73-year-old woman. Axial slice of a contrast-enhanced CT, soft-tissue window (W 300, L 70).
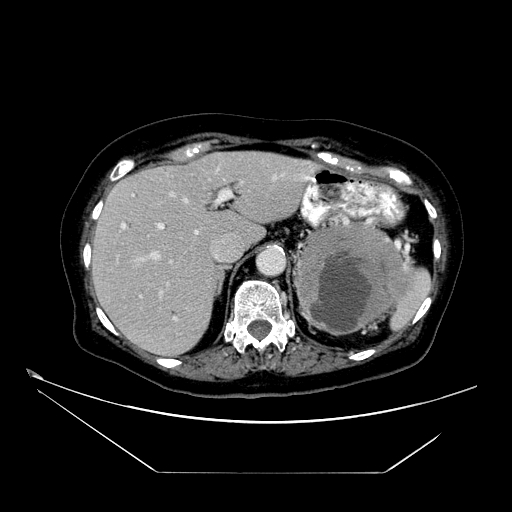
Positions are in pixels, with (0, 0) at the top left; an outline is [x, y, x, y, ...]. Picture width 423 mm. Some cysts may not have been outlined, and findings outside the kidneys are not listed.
FINDINGS: The region outlined for the tumor in the left kidney is seen; outline [334, 216, 353, 222, 366, 222, 385, 232, 398, 255, 404, 275, 401, 289, 388, 310, 365, 327, 338, 335, 315, 327, 301, 315, 293, 281, 307, 236, 327, 225].
IMPRESSION: The tumor in the left kidney proved to be clear cell renal cell carcinoma.